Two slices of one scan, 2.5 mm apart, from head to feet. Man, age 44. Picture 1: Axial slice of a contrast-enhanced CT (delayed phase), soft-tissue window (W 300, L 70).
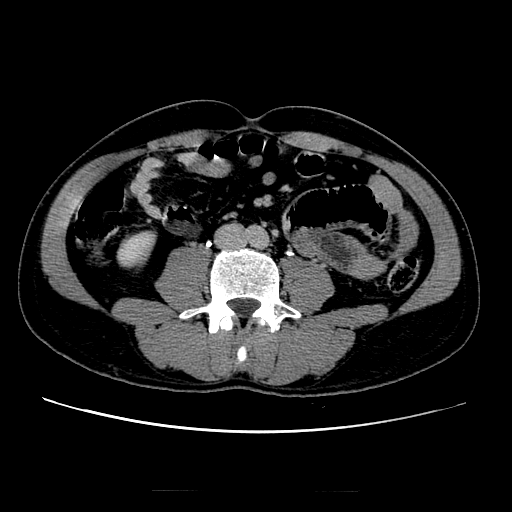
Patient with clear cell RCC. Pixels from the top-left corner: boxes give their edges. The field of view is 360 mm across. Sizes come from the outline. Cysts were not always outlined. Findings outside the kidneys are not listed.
The picture shows the right kidney, 36 mm in long axis; box (left=116, top=230, right=156, bottom=269).
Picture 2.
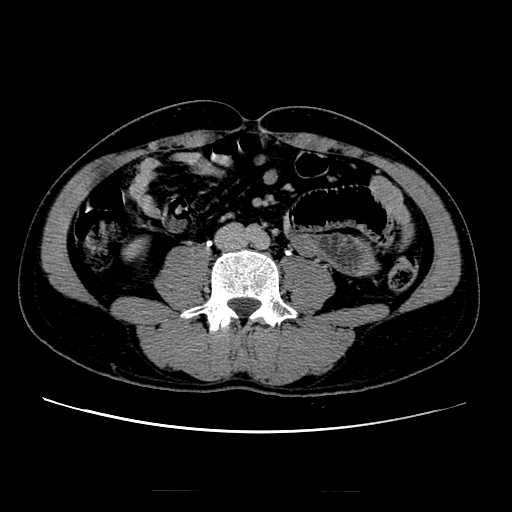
Right kidney: 24 × 17 mm, mean 50 HU; box (left=120, top=236, right=149, bottom=261).